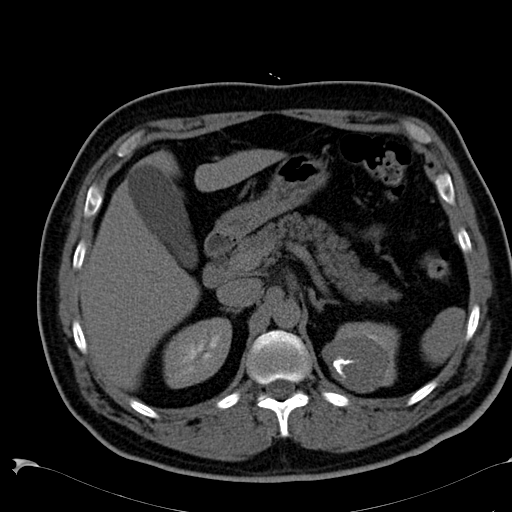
Picture 1: Axial slice of a delayed-phase CT, soft-tissue window.
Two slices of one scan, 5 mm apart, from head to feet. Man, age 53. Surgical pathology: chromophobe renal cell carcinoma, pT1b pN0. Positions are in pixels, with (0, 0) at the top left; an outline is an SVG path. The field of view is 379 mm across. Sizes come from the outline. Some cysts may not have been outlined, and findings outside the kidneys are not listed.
- Right kidney: 67 mm in long axis; outline M214 317L229 319L232 331L230 346L218 371L195 384L179 388L169 387L164 377L163 352L171 336L201 320Z
- Mass in the upper pole of the left kidney: 52 mm in long axis; outline M341 333H363L374 339L387 352L389 358L388 370L382 384L366 392H357L345 387L331 375L323 359L322 351L325 344Z
- Left kidney: outline M368 321L396 328L399 335L394 358L396 375L392 384L382 385L389 370L390 358L381 344L364 332L335 335L341 325Z
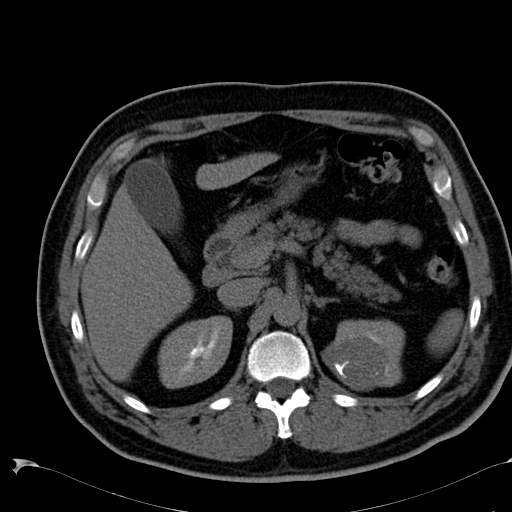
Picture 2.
- Right kidney: 70 × 46 mm; outline M216 315L230 318L232 323L230 348L217 373L201 382L177 388H168L161 383L158 354L162 341L170 331L191 320Z
- Mass in the upper pole of the left kidney: 51 × 40 mm; outline M363 335L380 343L386 351L388 361L382 383L366 391L352 389L344 384L325 365L321 356L332 341L345 336Z
- Left kidney: outline M350 319H386L401 326L404 332V342L399 361L402 376L400 382L390 386H379L389 363L385 348L364 334L345 335L333 340L339 322Z